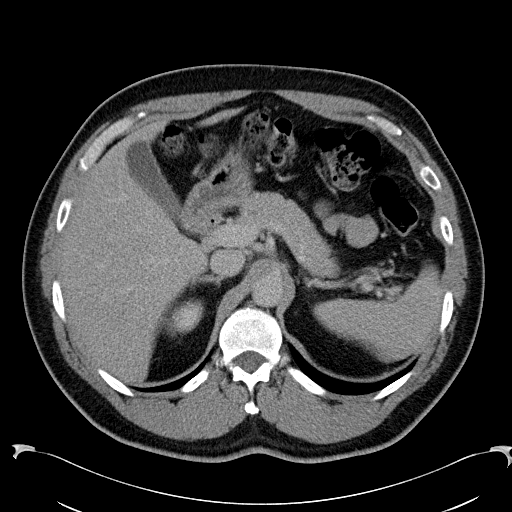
Axial slice of a contrast-enhanced CT, soft-tissue window.
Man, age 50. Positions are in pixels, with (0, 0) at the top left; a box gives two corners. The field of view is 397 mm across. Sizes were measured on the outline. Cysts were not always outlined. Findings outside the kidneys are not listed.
- Right kidney: 35 mm in long axis; box x1=166 y1=299 x2=203 y2=335